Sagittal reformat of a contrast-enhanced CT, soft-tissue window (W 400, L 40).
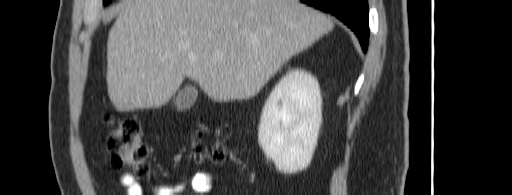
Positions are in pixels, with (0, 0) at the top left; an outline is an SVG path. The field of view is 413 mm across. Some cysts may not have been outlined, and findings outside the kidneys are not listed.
Right kidney: 86 × 50 mm, averaging 155 HU; outline M290 68H301L318 81L322 97V123L308 167L296 172H280L260 147V115L280 78Z.